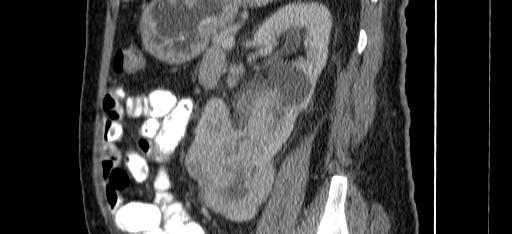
TECHNIQUE: Contrast-enhanced CT, sagittal reformat, soft-tissue window.
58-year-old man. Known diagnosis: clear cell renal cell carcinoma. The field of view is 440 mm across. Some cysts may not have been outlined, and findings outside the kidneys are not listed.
FINDINGS:
1. Left kidney (part 1 of 2): 53 mm in long axis.
2. Left kidney (part 2 of 2).
3. The picture shows a cyst or adjoining cysts in the left kidney, 147 × 79 mm.